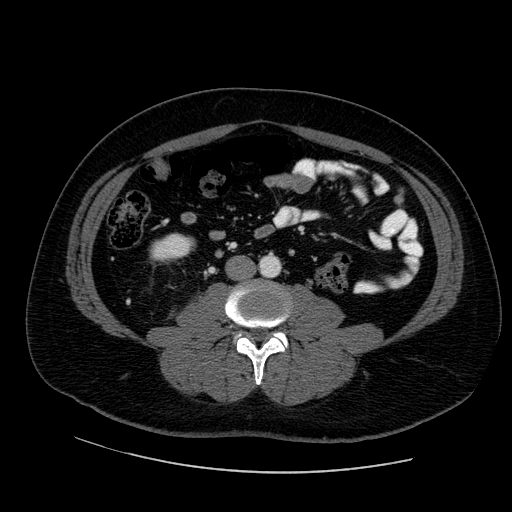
Contrast-enhanced CT, axial slice, soft-tissue window.
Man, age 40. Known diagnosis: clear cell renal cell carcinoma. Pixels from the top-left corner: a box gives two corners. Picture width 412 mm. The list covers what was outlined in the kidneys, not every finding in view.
- Right kidney: 41 × 23 mm; box x1=148 y1=232 x2=196 y2=262